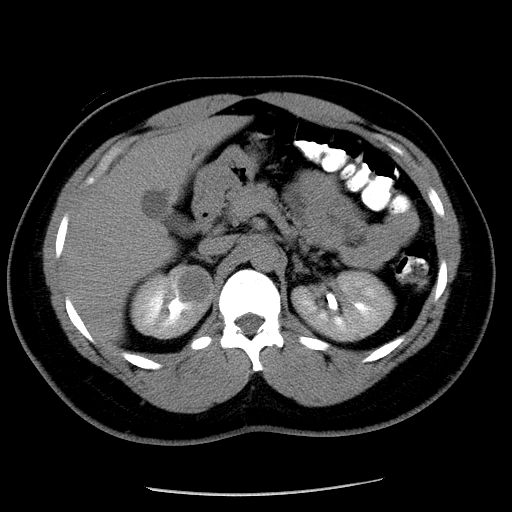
Picture 1: Axial slice of a delayed-phase CT, soft-tissue window (W 300, L 70).
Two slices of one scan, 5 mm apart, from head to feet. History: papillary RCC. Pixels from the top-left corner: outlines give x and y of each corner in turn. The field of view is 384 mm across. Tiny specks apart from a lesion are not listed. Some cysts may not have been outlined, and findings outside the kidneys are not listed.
Right kidney: <outline>180 264 195 265 181 270 175 279 175 288 180 300 198 303 209 295 212 282 211 303 197 324 187 332 169 339 159 339 138 332 129 313 131 299 137 286 155 272 167 273</outline>. The picture shows a right renal mass, 30 × 28 mm, about 55 HU; <outline>196 265 203 268 208 272 211 280 211 289 209 295 203 301 197 302 187 302 180 300 176 288 176 280 181 271 189 266</outline>. The left kidney is seen (80 × 55 mm); <outline>347 270 369 272 386 285 395 305 382 327 359 340 338 342 321 335 305 324 291 302 292 290 299 285 317 283</outline>.
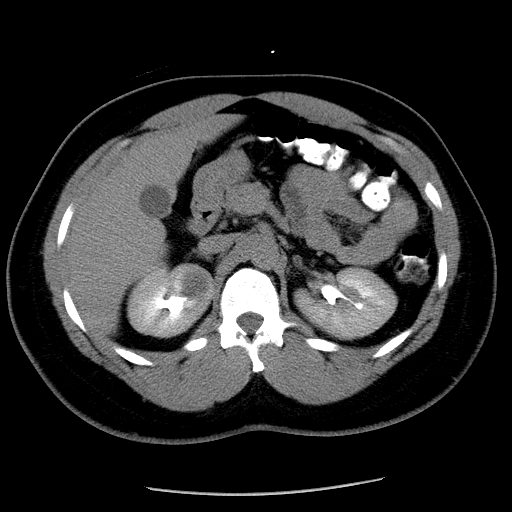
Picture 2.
The picture shows the right kidney, 72 mm in long axis; <outline>164 263 171 267 182 263 197 264 211 274 213 292 206 311 192 326 168 338 145 335 134 330 126 309 132 286 154 266</outline>. A right renal mass is seen (25 × 23 mm, about 55 HU); <outline>191 268 198 268 204 270 208 276 208 289 204 296 199 298 190 299 184 296 179 291 180 278 183 272</outline>. Left kidney: 79 × 56 mm; <outline>347 267 368 269 393 289 397 299 392 316 368 335 350 340 329 336 306 321 294 303 293 293 298 288 306 287 312 282 324 281</outline>.